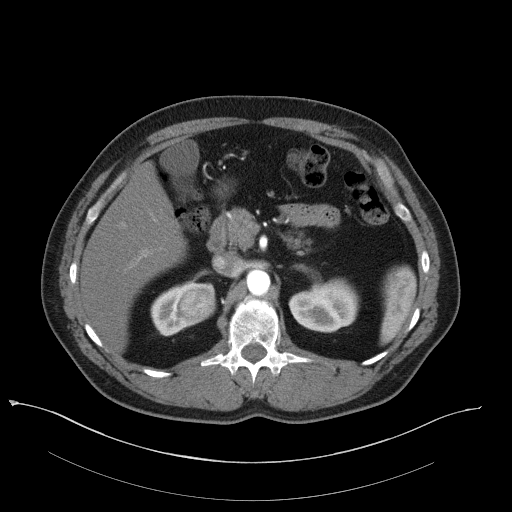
Picture 1: Axial slice of an arterial-phase CT, soft-tissue window (W 400, L 50).
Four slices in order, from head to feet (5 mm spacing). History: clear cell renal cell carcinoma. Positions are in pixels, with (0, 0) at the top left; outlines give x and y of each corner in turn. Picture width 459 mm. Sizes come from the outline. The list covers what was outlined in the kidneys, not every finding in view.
FINDINGS:
1. Right kidney: mean 120 HU; <outline>187 281 212 284 214 293 202 286 187 289 179 304 182 315 197 324 172 335 160 334 153 324 150 311 157 295</outline>.
2. Mass in the upper pole of the right kidney: 35 × 30 mm, mean 100 HU; <outline>202 287 212 290 215 300 215 308 212 315 199 322 193 322 182 315 179 309 179 304 187 290</outline>.
3. Left kidney: 63 mm in long axis; <outline>341 278 355 290 358 308 355 319 350 325 334 331 310 330 300 325 290 311 291 295 308 289 316 282</outline>.
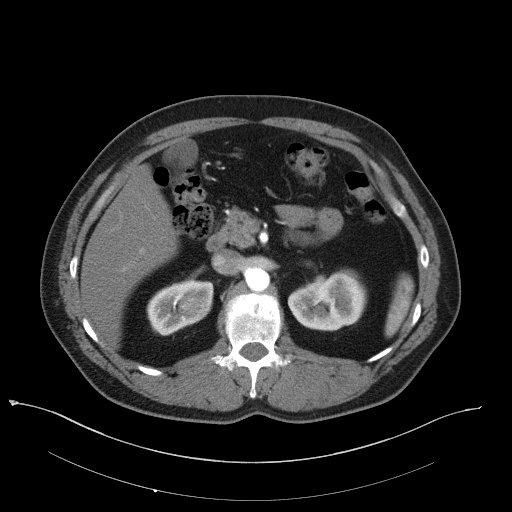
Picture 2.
FINDINGS:
1. The right kidney is seen; <outline>184 280 212 282 213 291 211 304 207 295 197 292 187 295 180 303 184 314 202 319 168 335 161 335 152 330 147 318 146 305 158 290</outline>.
2. The outer part of the mass in the upper pole of the right kidney is seen (28 × 22 mm); <outline>197 293 207 295 211 305 207 314 202 317 190 316 184 314 181 309 181 303 182 300 187 295</outline>.
3. The left kidney is seen (72 × 52 mm); <outline>341 269 351 269 358 274 366 289 366 303 360 317 354 323 336 330 312 329 301 325 290 310 288 299 290 293 312 281 317 275 328 277</outline>.
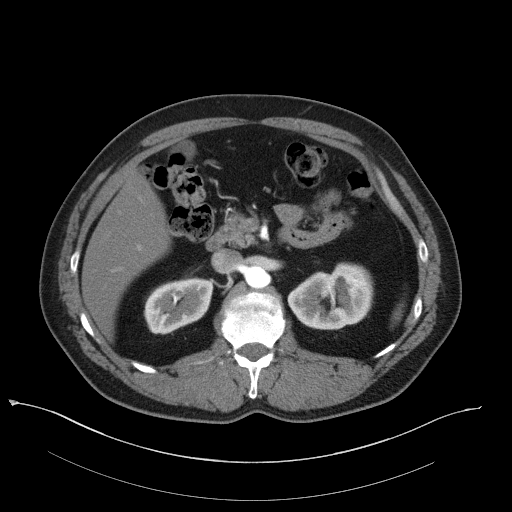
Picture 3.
FINDINGS:
1. The picture shows the right kidney, 71 mm in long axis; <outline>193 277 212 281 211 299 202 318 166 334 153 333 148 328 144 307 152 290 170 281</outline>.
2. The left kidney is seen (79 × 56 mm); <outline>341 263 358 264 368 270 371 276 373 291 371 307 355 323 337 329 317 329 303 324 290 309 287 299 290 292 316 272 330 274 336 264</outline>.
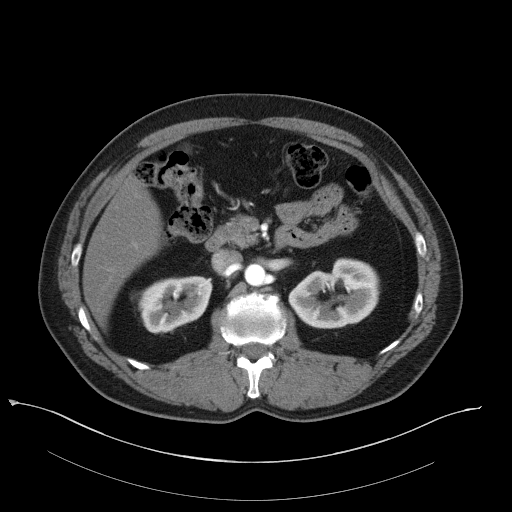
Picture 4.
FINDINGS:
1. The picture shows the right kidney, 73 × 47 mm; <outline>196 275 211 281 212 289 206 309 198 319 165 332 154 333 146 329 138 308 142 290 158 280</outline>.
2. Left kidney: 84 × 60 mm; <outline>336 259 359 260 375 269 379 280 376 305 370 314 355 323 333 328 308 325 290 305 290 291 300 280 316 270 330 272</outline>.